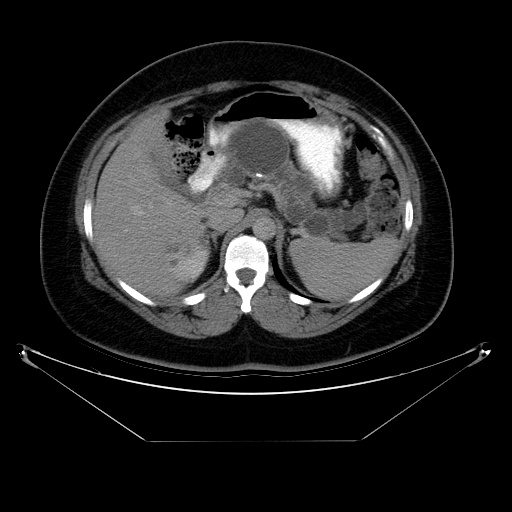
Contrast-enhanced CT, axial slice, soft-tissue window (W 400, L 90).
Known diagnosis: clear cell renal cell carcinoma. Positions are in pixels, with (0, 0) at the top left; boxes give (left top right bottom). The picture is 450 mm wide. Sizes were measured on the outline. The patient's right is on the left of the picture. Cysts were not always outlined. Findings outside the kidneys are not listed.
- Right kidney: 1.6 cm in long axis, averaging 95 HU; box (166 255 176 270)